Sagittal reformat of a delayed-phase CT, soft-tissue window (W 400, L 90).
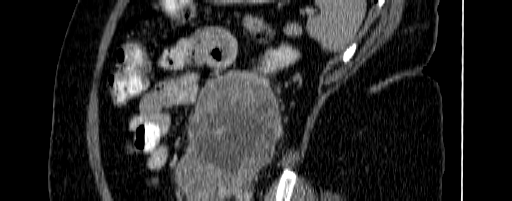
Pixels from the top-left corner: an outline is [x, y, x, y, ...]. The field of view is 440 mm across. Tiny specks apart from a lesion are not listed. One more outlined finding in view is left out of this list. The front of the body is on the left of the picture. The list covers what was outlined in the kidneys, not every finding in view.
- Left kidney: outline [280, 44, 289, 44, 298, 50, 299, 57, 294, 63, 269, 76, 270, 86, 251, 72, 259, 64, 266, 50, 271, 47, 275, 49]